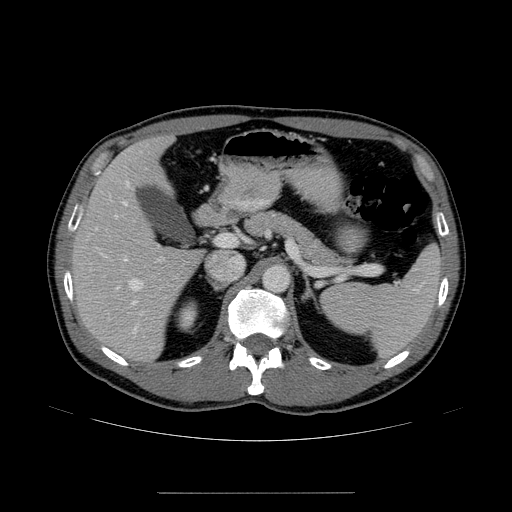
Contrast-enhanced CT, axial slice, soft-tissue window.
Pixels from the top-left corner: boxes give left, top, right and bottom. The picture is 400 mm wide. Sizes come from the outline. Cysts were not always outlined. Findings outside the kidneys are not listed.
- Right kidney: 26 mm in long axis; <box>177 300 197 331</box>